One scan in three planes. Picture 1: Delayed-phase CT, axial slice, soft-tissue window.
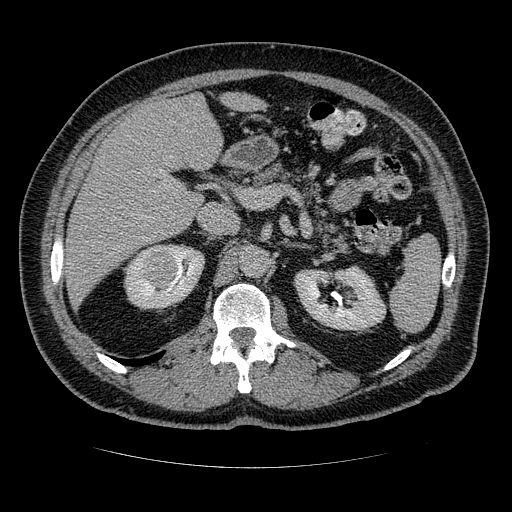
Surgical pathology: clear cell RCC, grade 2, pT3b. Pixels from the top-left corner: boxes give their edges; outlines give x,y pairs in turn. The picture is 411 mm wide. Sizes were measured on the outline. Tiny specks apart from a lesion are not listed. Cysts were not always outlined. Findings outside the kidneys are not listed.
FINDINGS:
1. The picture shows a right renal mass, 34 mm in long axis; outline (150,249,167,249,176,256,178,261,179,271,177,277,170,286,165,288,156,288,151,286,140,276,139,271,142,257).
2. The picture shows the right kidney, outline (161,244,181,244,204,254,205,263,196,285,177,304,159,310,141,309,127,300,123,287,124,268,141,250).
3. The picture shows the left kidney, 80 mm in long axis; outline (357,265,372,278,386,306,384,318,362,331,340,330,323,325,310,316,301,303,293,285,295,273,303,269,334,272).
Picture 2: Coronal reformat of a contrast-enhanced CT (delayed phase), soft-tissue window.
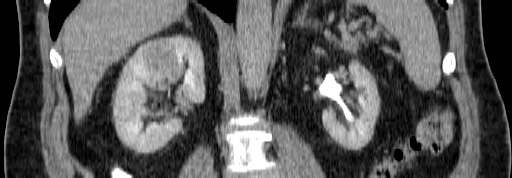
FINDINGS:
1. The right kidney is seen (103 × 71 mm); outline (172,34,184,34,197,41,203,53,204,99,178,113,182,130,162,149,154,152,135,152,121,142,112,118,113,94,122,66,142,44,139,60,145,74,157,80,169,78,177,81,182,74,176,46,168,38).
2. A right renal mass is seen (40 × 33 mm); outline (156,37,164,37,174,44,179,56,181,74,177,80,173,80,169,77,160,77,157,79,149,77,145,74,141,65,140,54,143,45,147,41).
3. The picture shows the left kidney, 73 × 48 mm; outline (351,59,358,60,373,74,380,101,374,133,369,142,360,149,345,149,327,133,321,120,321,112,328,105,327,88,317,79,324,77,339,66,347,67).
4. Outer part of the cyst in the middle part of the left kidney: 6 × 5 mm; box (left=358, top=87, right=364, bottom=92).
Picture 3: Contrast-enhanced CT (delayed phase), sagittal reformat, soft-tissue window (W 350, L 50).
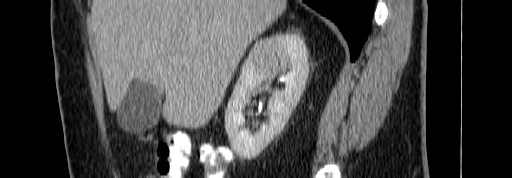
FINDINGS:
1. The picture shows the right kidney, outline (280,31,283,33,287,31,298,31,304,37,310,63,310,73,304,93,284,130,255,158,240,158,229,143,224,126,224,110,243,62,247,57,253,74,259,78,272,78,272,86,283,87,278,83,277,76,286,71,289,56,282,44,271,35).
2. A right renal mass is seen (35 mm in long axis); outline (264,37,270,37,279,41,286,49,288,56,288,64,286,70,282,74,278,75,275,77,259,77,253,73,249,64,248,57,249,50,255,41).
Over the whole scan the right renal mass measures 34 × 33 mm across and 35 mm from top to bottom, about 20 mL.